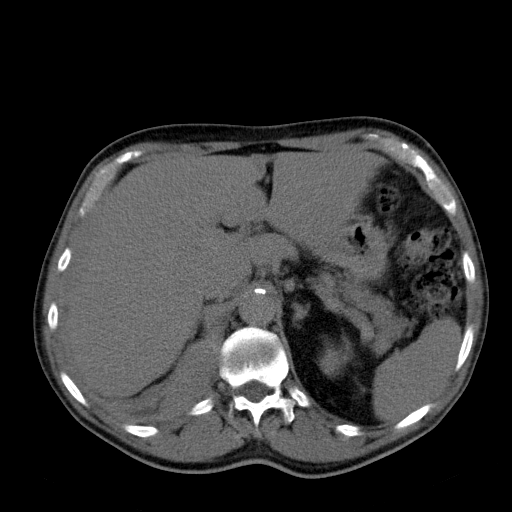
Axial slice of a delayed-phase CT, soft-tissue window (W 400, L 90).
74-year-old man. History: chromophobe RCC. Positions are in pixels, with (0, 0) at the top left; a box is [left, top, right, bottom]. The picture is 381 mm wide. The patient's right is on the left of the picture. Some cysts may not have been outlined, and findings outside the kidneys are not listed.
[{"finding": "left kidney", "details": "3.2 × 2.4 cm, averaging 25 HU", "box": "[317, 338, 353, 377]"}]